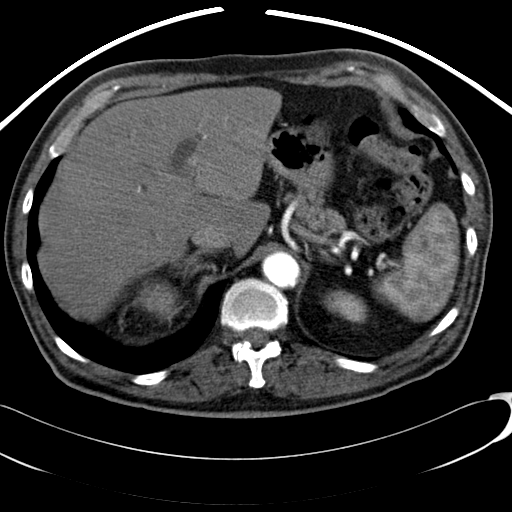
Axial slice of an arterial-phase CT, soft-tissue window (W 450, L 110).
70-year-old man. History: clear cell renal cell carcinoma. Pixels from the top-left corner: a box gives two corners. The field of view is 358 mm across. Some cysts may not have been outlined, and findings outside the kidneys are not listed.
- Edge of the mass in the right kidney: 3.3 × 2.7 cm; box x1=133 y1=280 x2=179 y2=321
- Left kidney: 3.6 × 2.0 cm; box x1=322 y1=288 x2=368 y2=323